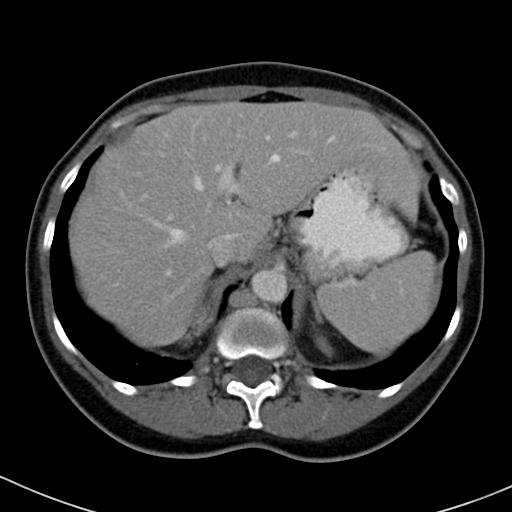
Venous-phase CT, axial slice, soft-tissue window (W 450, L 110).
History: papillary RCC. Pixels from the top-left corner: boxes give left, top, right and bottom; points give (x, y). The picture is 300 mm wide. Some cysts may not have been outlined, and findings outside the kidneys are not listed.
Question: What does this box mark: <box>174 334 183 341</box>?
Answer: Right kidney (part 1 of 2).
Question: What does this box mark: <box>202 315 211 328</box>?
Answer: Right kidney (part 2 of 2), 9 × 5 mm.
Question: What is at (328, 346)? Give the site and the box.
Answer: Left kidney, 14 × 7 mm, averaging 55 HU; <box>315 334 332 353</box>.